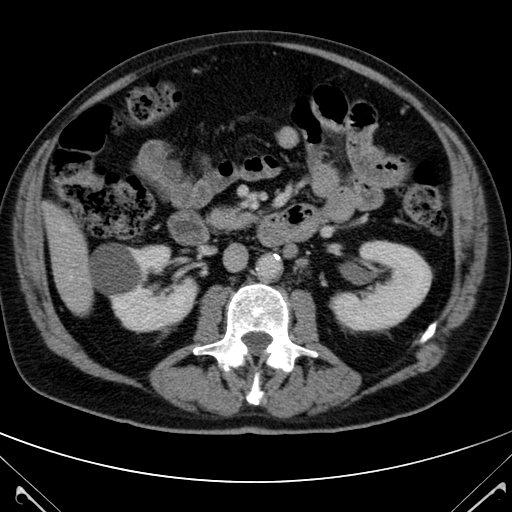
Picture 1: Venous-phase CT, axial slice, soft-tissue window (W 350, L 50).
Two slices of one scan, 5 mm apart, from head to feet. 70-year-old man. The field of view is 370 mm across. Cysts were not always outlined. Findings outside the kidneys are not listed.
Cyst in the middle part of the right kidney: 4.2 × 3.9 cm. The right kidney is seen. The picture shows the left kidney, 7.9 × 6.5 cm.
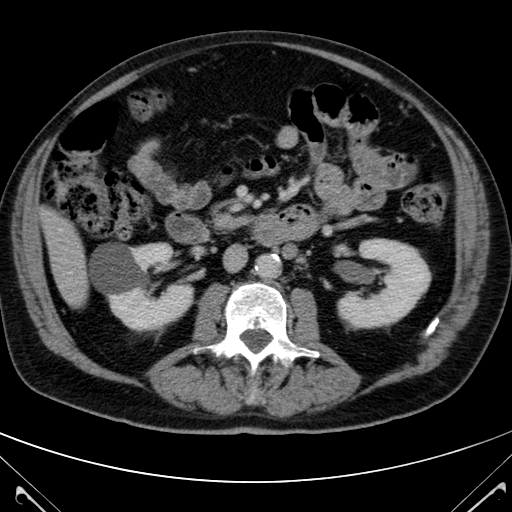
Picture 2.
A cyst in the middle part of the right kidney is seen (4.4 × 4.0 cm). The right kidney is seen. Left kidney: 7.6 × 6.1 cm.